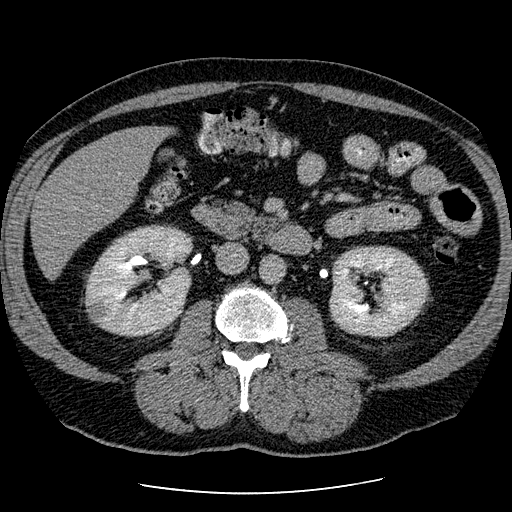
Picture 1: Axial slice of a contrast-enhanced CT (delayed phase), soft-tissue window (W 360, L 60).
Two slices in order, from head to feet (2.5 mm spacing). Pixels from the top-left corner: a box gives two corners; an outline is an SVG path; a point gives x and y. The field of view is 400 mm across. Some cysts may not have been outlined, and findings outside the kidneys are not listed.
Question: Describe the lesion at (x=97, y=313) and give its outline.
Answer: Outer part of the right renal cyst, 19 mm in long axis; outline M102 301L108 308L105 311L106 314L96 319L94 323H92L88 318V313L85 310L86 307L88 305Z.
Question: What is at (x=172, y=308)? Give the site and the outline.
Answer: Right kidney, 101 × 78 mm, about 130 HU; outline M151 225L180 229L191 237L192 249L184 261L189 269L191 283L180 315L164 328L140 336L119 335L95 323L97 319L106 315L109 308L101 300L85 306V285L90 270L112 240L135 228Z.
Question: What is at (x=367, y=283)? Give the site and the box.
Answer: Left kidney (part 1 of 2), 6 × 4 mm; box x1=363 y1=279 x2=369 y2=285.
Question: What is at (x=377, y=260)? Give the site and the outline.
Answer: Left kidney (part 2 of 2), 82 × 75 mm, about 125 HU; outline M353 247L396 248L416 260L427 279L429 292L420 314L392 335L374 337L349 333L339 328L330 316L332 264L338 255Z.
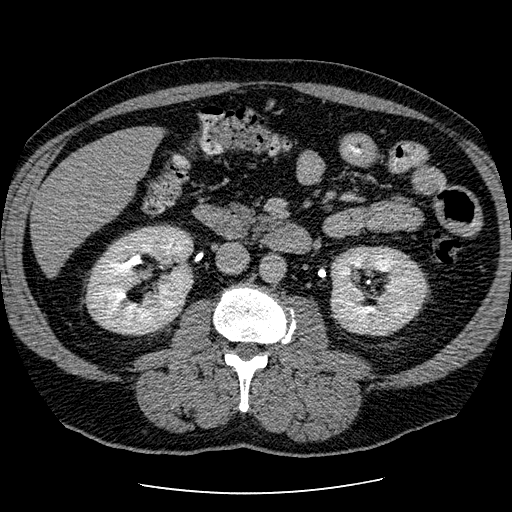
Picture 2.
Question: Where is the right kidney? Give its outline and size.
Answer: Outline M169 225L187 232L193 243V251L186 260L192 269L193 281L180 313L172 322L153 332L127 335L111 331L92 319L85 302L88 277L96 261L113 240L137 228Z, 101 × 78 mm, averaging 130 HU.
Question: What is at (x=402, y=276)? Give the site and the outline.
Answer: Left kidney, 80 × 73 mm, about 120 HU; outline M360 246H385L408 255L419 264L428 286L419 312L409 323L388 335L358 334L342 328L332 318L330 308V267L336 256Z.